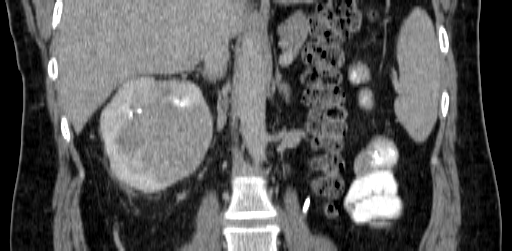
Contrast-enhanced CT (delayed phase), coronal reformat, soft-tissue window.
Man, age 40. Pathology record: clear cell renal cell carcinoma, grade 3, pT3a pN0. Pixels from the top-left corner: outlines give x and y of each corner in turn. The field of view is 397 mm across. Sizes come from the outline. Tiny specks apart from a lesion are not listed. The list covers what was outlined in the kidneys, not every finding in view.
- Right kidney (part 1 of 2): <outline>136 77 156 79 133 90 127 108 118 113 113 119 109 140 126 173 156 184 159 187 158 192 140 192 120 185 109 172 100 134 102 110 121 84</outline>
- Right kidney (part 2 of 2): <outline>187 80 196 84 201 90 205 101 194 90 180 81</outline>
- Region outlined for the mass in the right kidney: <outline>173 77 198 94 208 106 212 116 212 136 201 164 190 176 160 188 154 182 129 176 119 162 110 139 114 119 118 113 127 108 133 90 139 90 150 81 170 80</outline>